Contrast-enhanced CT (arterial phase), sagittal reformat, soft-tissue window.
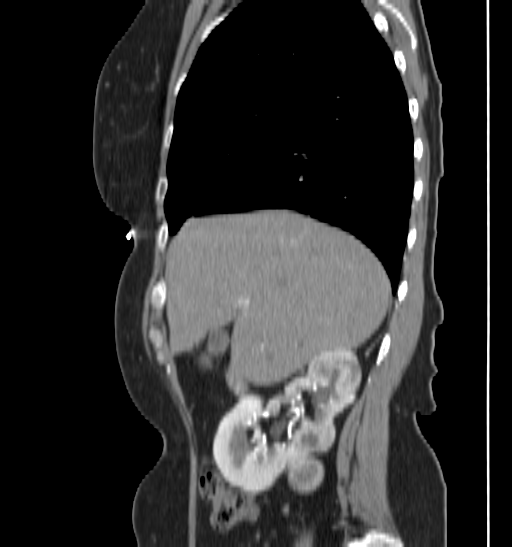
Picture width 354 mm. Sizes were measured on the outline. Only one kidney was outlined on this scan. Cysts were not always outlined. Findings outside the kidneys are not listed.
Right kidney. Right renal mass: 47 mm in long axis.
Tissue diagnosis of the right renal mass: chromophobe renal cell carcinoma.